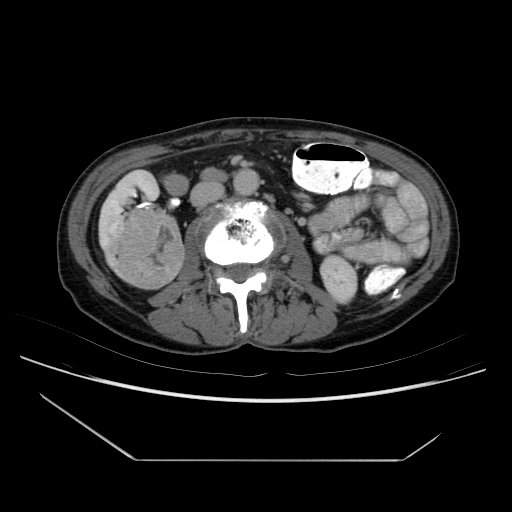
Picture 1: Contrast-enhanced CT, axial slice, soft-tissue window (W 450, L 110).
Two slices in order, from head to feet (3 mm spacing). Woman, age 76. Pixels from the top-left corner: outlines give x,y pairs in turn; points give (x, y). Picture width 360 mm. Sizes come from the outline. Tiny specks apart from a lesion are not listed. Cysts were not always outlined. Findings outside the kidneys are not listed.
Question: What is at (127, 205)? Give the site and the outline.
Answer: Right kidney; outline (146,170,157,180,160,193,156,202,165,211,134,209,118,231,116,266,120,274,131,285,116,276,104,259,98,240,98,219,103,200,115,182,131,171).
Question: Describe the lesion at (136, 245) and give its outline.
Answer: Tumor in the right kidney, 5.8 × 4.8 cm; outline (155,209,174,216,183,248,181,266,171,282,156,289,133,286,118,270,117,237,134,210).
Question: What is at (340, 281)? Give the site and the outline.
Answer: Left kidney, 3.6 cm in long axis; outline (336,255,348,261,356,274,356,290,351,300,347,303,339,303,324,286,320,266,323,259,327,256).
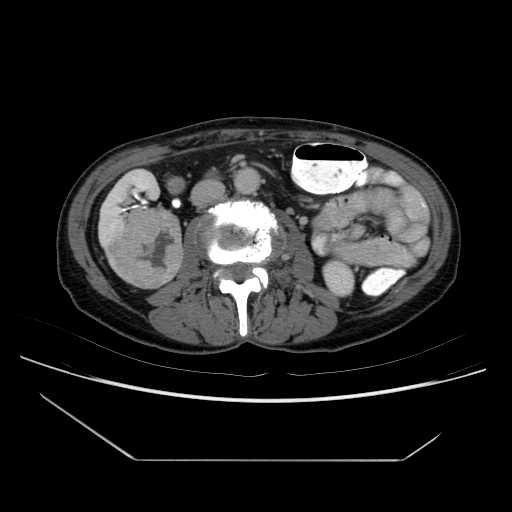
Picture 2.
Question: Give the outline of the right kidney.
Answer: Outline (134,168,145,168,155,176,160,189,157,201,149,205,155,207,160,202,164,208,136,209,129,213,114,239,112,253,115,269,123,279,111,268,99,243,97,230,99,209,104,197,119,177).
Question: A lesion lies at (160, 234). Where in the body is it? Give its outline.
Answer: Tumor in the right kidney, 6.0 × 5.0 cm; outline (142,208,162,208,171,210,179,222,182,248,180,266,172,279,157,288,134,286,125,282,116,269,113,252,116,236,131,211).
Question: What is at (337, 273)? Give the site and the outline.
Answer: Left kidney, 2.8 × 2.1 cm; outline (327,261,340,261,346,264,351,269,354,282,352,291,349,294,340,297,327,287,322,270,324,264).
Pathology of the tumor in the right kidney: clear cell RCC.